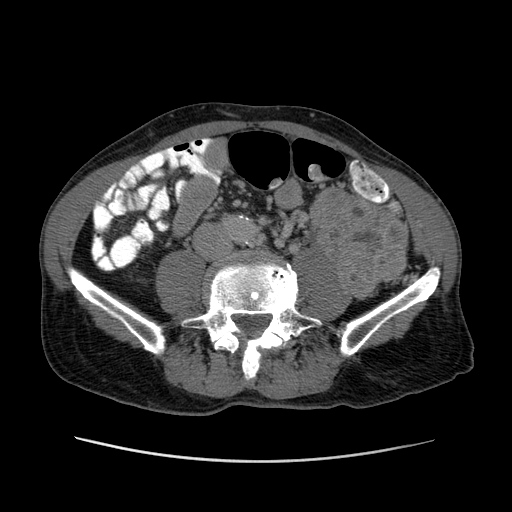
Picture 1: Axial slice of a delayed-phase CT, soft-tissue window.
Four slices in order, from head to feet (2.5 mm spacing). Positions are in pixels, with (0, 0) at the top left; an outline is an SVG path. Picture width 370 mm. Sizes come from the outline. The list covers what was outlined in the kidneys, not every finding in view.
- Tumor in the left kidney: 86 × 65 mm; outline M334 186L377 205L404 221L408 230L407 264L400 278L381 281L366 295H354L344 289L333 264L314 240L309 210L315 195Z
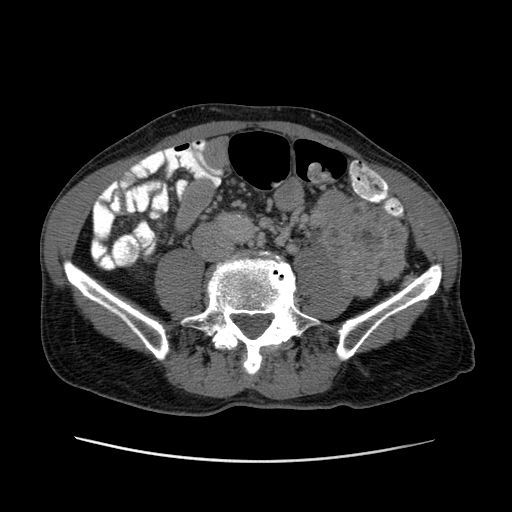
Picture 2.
- Outer part of the tumor in the left kidney: 83 × 62 mm; outline M335 188L366 202L406 225L408 231L406 264L399 278L381 280L373 291L359 295L342 284L336 265L330 261L317 240L318 225L310 214L322 192Z
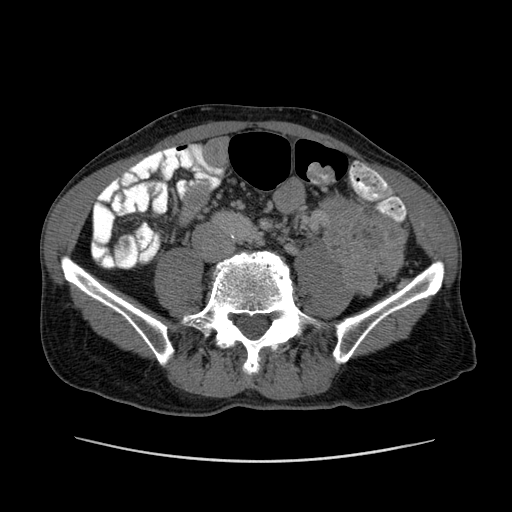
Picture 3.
- Outer part of the tumor in the left kidney: 76 mm in long axis; outline M337 193L363 204L400 225L407 232L403 266L393 275L379 276L371 290L358 292L345 283L339 267L330 258L322 241L323 227L314 212L328 195Z
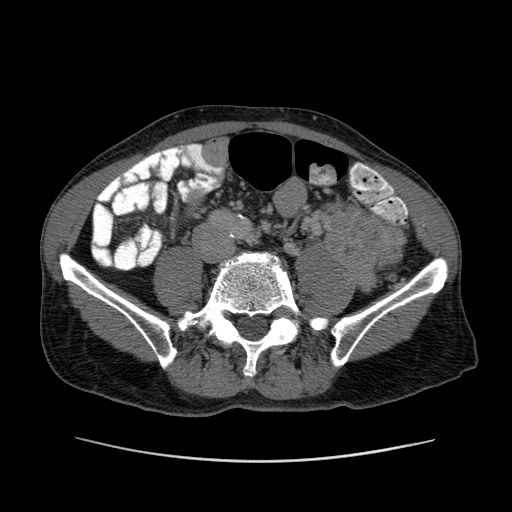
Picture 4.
- Edge of the tumor in the left kidney: 71 × 52 mm; outline M339 199L355 203L404 233L406 239L401 261L393 268L378 271L371 288L361 289L349 283L344 269L328 251L324 240L325 231L321 211L326 202Z
The tumor in the left kidney proved to be renal cell carcinoma of the clear cell type.